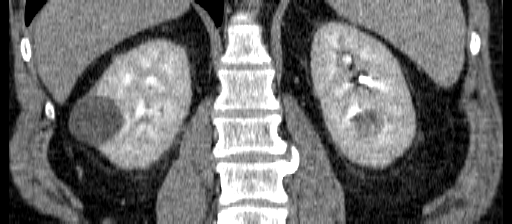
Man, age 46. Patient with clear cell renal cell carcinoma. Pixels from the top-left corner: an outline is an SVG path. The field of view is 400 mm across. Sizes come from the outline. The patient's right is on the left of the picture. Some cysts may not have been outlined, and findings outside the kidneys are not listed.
A cyst in the middle part of the right kidney is seen (45 mm in long axis); outline M92 90L99 95L110 96L115 100L125 119L121 131L112 139L93 146L78 139L69 126L73 106Z. Right kidney: 110 mm in long axis; outline M150 38H168L184 46L190 64L192 94L187 114L171 146L147 169H118L95 145L105 143L119 133L126 118L115 100L110 95H98L93 86L115 55Z. The left kidney is seen (124 × 72 mm); outline M325 22H346L373 36L394 54L402 70L416 113L417 133L408 149L382 169H370L351 162L339 153L326 130L320 102L313 92L310 72L313 35L318 26Z. Left renal mass: 26 × 23 mm; outline M371 109L378 112L383 123V127L380 133L374 137L358 136L351 120L356 112Z.
Coronal reformat of a contrast-enhanced CT (delayed phase), soft-tissue window.